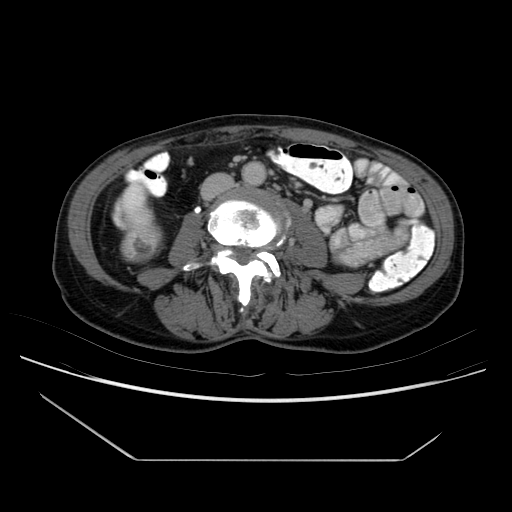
Picture 1: Axial slice of a contrast-enhanced CT, soft-tissue window (W 450, L 110).
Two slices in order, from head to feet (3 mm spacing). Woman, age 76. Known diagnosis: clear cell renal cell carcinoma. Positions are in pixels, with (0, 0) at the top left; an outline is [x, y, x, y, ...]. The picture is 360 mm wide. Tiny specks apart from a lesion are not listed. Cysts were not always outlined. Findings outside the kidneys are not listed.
FINDINGS:
1. The right kidney is seen (3.3 cm in long axis); outline [136, 184, 146, 191, 149, 204, 154, 211, 155, 222, 152, 224, 136, 226, 132, 230, 131, 224, 125, 218, 118, 206, 117, 199, 126, 187].
2. The picture shows the edge of the tumor in the right kidney, 3.4 × 2.4 cm; outline [155, 224, 160, 226, 163, 237, 157, 254, 144, 262, 134, 262, 123, 259, 119, 248, 120, 242, 124, 236, 139, 226].
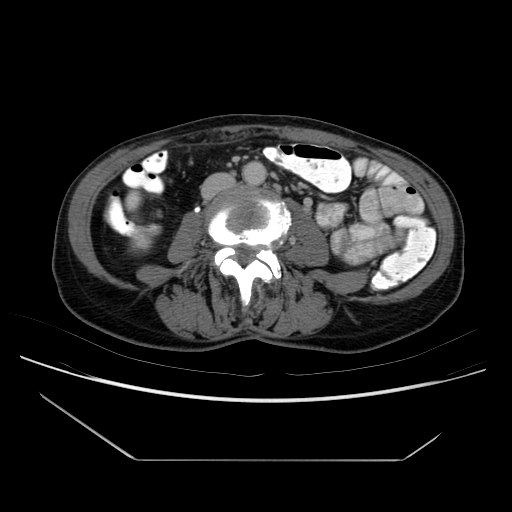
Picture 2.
FINDINGS:
1. The picture shows the right kidney, 1.7 cm in long axis, averaging 135 HU; outline [131, 190, 140, 191, 143, 197, 140, 211, 138, 213, 128, 212, 124, 204, 124, 199, 127, 192].
2. The picture shows the edge of the tumor in the right kidney, 2.0 × 1.4 cm; outline [144, 234, 153, 239, 153, 243, 148, 252, 138, 255, 128, 252, 129, 241].